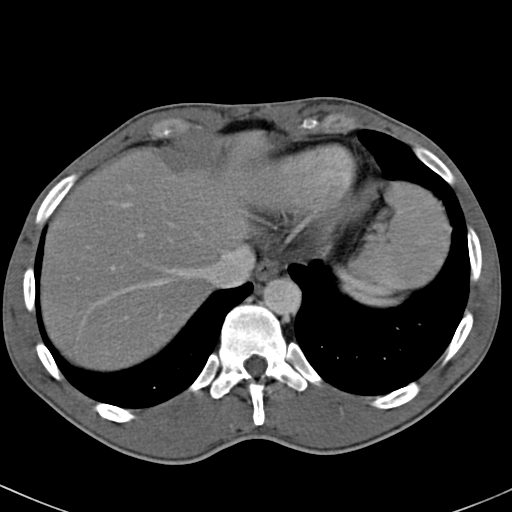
Axial slice of a contrast-enhanced CT, soft-tissue window.
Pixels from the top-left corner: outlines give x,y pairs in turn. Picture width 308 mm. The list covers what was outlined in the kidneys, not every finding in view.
The picture shows the outer part of the region outlined for the mass in the left kidney, outline (339,265,347,265,358,277,387,290,393,298,392,302,369,304,351,296,343,288,338,272).